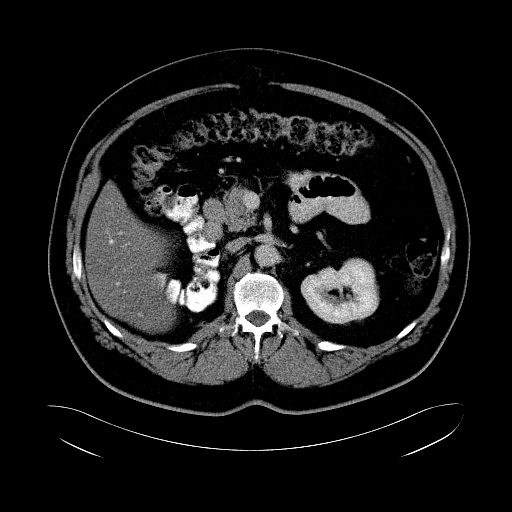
Picture 1: Venous-phase CT, axial slice, soft-tissue window (W 300, L 70).
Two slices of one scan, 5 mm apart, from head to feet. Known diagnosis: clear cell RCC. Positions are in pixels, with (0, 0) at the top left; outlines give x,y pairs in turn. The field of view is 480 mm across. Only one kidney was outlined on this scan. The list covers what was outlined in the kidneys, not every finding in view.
FINDINGS: The picture shows the left kidney, 76 × 62 mm; outline (349,258,361,258,373,267,379,298,373,313,360,320,334,323,323,320,310,309,300,288,306,276,328,266,338,270).
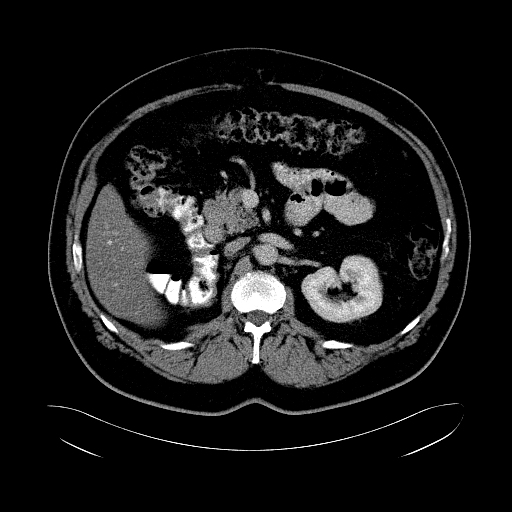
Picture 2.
FINDINGS: The picture shows the left kidney, 78 mm in long axis; outline (360,255,369,258,377,267,381,282,381,304,377,310,364,317,343,322,326,320,314,312,301,288,302,280,306,275,324,266,330,266,337,271,343,259,347,256).